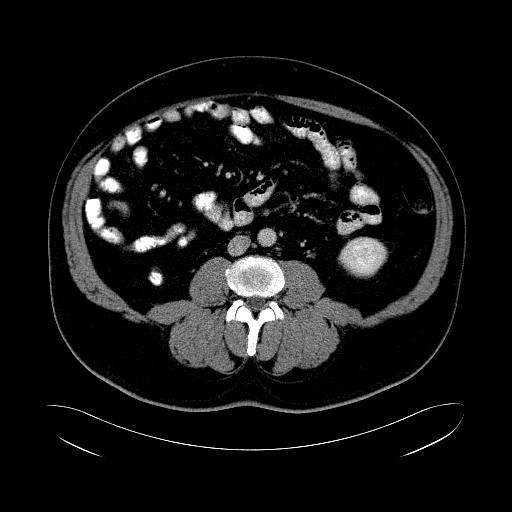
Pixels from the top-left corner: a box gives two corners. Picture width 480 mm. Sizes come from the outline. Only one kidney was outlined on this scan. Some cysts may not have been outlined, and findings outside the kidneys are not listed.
The left kidney is seen (4.9 cm in long axis); box x1=338 y1=237 x2=388 y2=277.
Axial slice of a contrast-enhanced CT (venous phase), soft-tissue window (W 300, L 70).